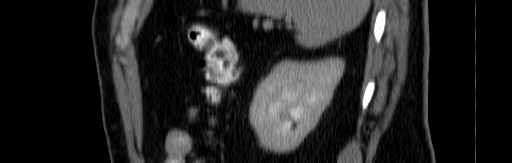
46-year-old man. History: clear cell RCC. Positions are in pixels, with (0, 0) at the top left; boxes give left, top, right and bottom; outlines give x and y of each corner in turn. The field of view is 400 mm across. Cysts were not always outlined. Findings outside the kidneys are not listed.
- Left renal cyst: 6 × 4 mm; <box>291 122 296 129</box>
- Left kidney: 94 × 56 mm; <outline>342 58 345 66 332 98 316 127 299 146 289 152 273 152 260 146 249 113 254 90 279 61</outline>
Sagittal reformat of a contrast-enhanced CT (delayed phase), soft-tissue window (W 450, L 110).